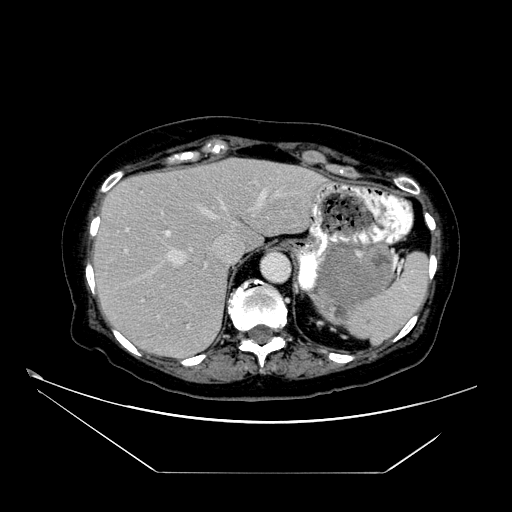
Picture 1: Axial slice of a contrast-enhanced CT, soft-tissue window (W 300, L 70).
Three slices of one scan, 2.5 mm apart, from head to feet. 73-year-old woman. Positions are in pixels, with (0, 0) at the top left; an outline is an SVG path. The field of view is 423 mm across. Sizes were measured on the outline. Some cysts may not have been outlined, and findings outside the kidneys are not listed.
FINDINGS: Edge of the region outlined for the tumor in the left kidney: outline M373 261L378 266L377 270L379 276L373 291L351 305L344 319L332 321L324 316L317 303L323 275L329 271L347 275L351 271H361L371 267Z.
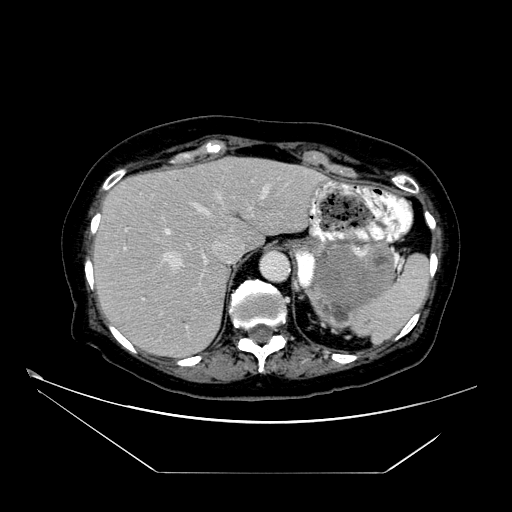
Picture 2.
FINDINGS: The picture shows the edge of the region outlined for the tumor in the left kidney, outline M335 245L357 257H363L369 252H377L388 267V278L379 293L351 311L348 324L342 329H336L319 319L313 309L308 293L320 257Z.
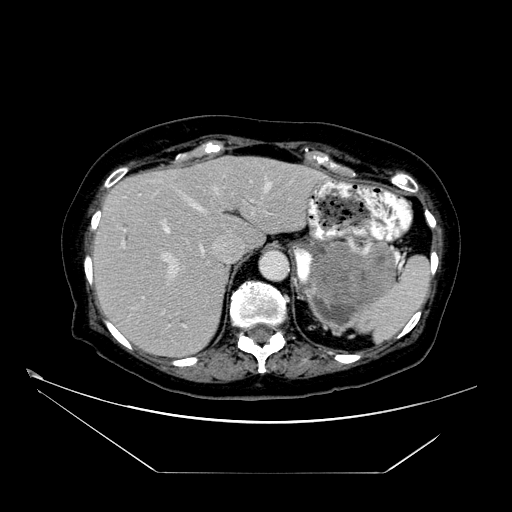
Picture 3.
FINDINGS: The region outlined for the tumor in the left kidney is seen; outline M330 242H346L356 252L365 251L368 246L376 244L387 256L393 277L377 299L357 312L351 327L336 333L314 316L304 292L311 279L313 261Z.